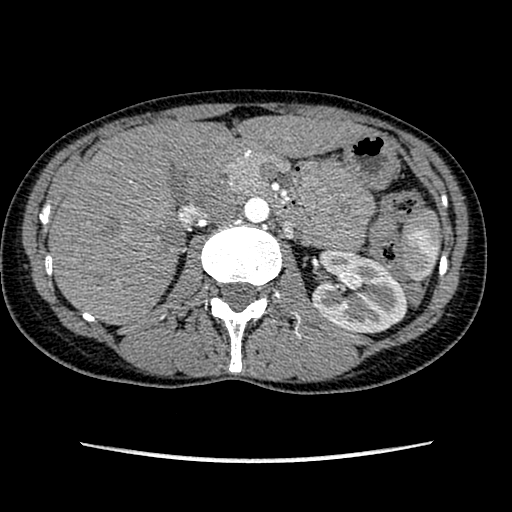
Picture 1: Contrast-enhanced CT (arterial phase), axial slice, soft-tissue window (W 350, L 50).
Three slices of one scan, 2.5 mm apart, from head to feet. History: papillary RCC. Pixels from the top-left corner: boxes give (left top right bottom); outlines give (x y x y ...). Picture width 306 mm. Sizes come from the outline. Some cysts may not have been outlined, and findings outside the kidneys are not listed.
The left kidney is seen (63 × 46 mm); outline (327 250 352 252 379 263 398 281 403 291 405 310 402 318 388 328 372 333 348 330 331 323 320 313 312 299 312 294 319 284 320 252).
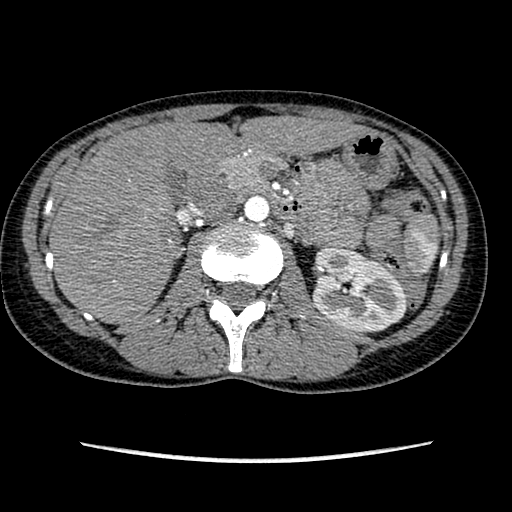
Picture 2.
The right kidney is seen (3 × 2 mm); box (176 252 180 256). Left kidney: 64 mm in long axis; outline (326 247 357 252 378 262 397 280 403 291 405 309 403 316 385 328 374 331 346 329 327 318 316 308 312 298 316 284 317 252).
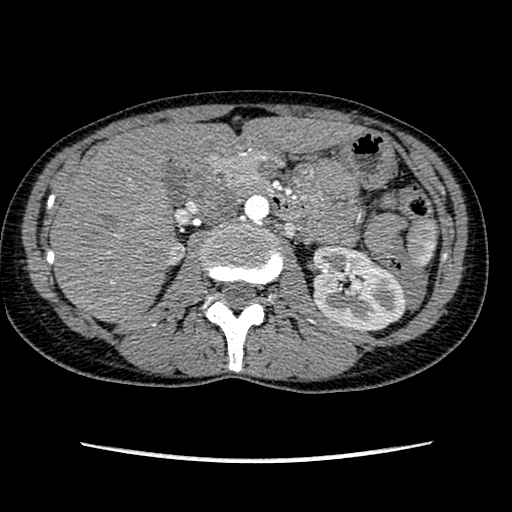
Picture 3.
Right kidney: 15 × 9 mm, mean 120 HU; outline (176 243 181 243 183 247 183 254 181 259 176 264 169 265 167 261 169 250). Left kidney: 65 × 44 mm; outline (332 246 364 253 399 283 404 300 402 315 376 330 348 328 329 319 319 310 314 299 315 251 321 247).